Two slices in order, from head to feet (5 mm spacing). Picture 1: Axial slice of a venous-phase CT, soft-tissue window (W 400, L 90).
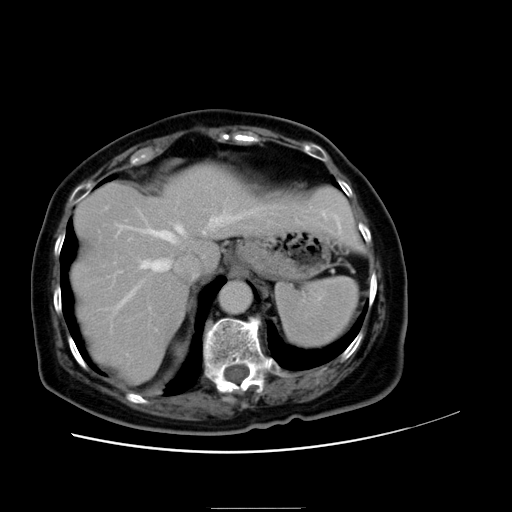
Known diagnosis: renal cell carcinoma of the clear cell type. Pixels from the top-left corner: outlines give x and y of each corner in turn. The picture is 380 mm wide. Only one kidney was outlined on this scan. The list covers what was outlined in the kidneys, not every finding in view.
Right kidney: 14 × 6 mm, about 60 HU; <outline>181 343 185 343 186 345 181 359 177 359 176 350</outline>.
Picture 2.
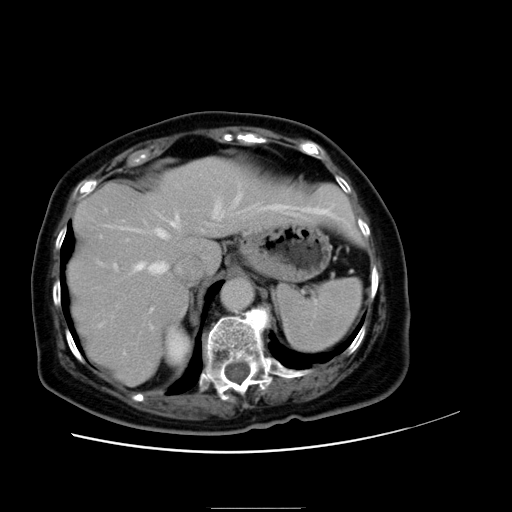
The right kidney is seen (37 mm in long axis); <outline>173 326 182 326 192 341 190 357 178 375 167 365 164 356 166 334 169 328</outline>.